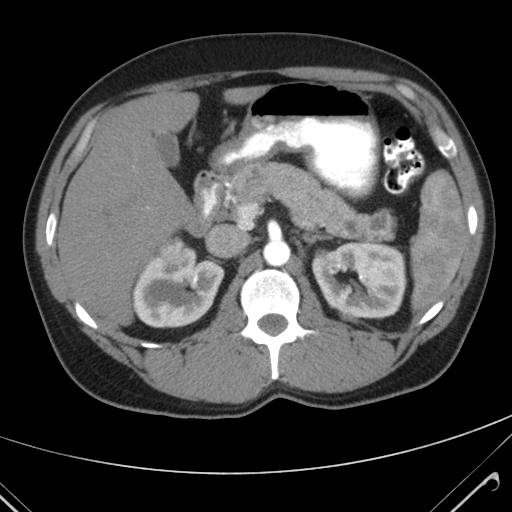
Arterial-phase CT, axial slice, soft-tissue window (W 400, L 40), mean of 3 thin slices.
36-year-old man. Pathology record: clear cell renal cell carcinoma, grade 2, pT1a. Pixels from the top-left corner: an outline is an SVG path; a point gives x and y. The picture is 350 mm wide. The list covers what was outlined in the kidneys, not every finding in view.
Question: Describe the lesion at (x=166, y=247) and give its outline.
Answer: Mass in the right kidney, 2.2 × 1.9 cm, mean 90 HU; outline M172 237H179L188 249L183 260L176 264L167 263L158 256V249L161 242Z.
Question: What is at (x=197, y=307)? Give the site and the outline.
Answer: Right kidney, 6.7 × 5.2 cm; outline M188 247L194 249L197 261L210 260L223 269V278L212 305L194 322L178 327H155L138 317L134 305V288L139 275L154 257L177 265L185 257Z.
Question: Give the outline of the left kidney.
Answer: Outline M351 242H368L395 249L402 254L405 285L401 303L394 314L382 317H358L339 311L327 303L313 270L314 258L324 259L328 251Z, 6.7 × 5.4 cm.